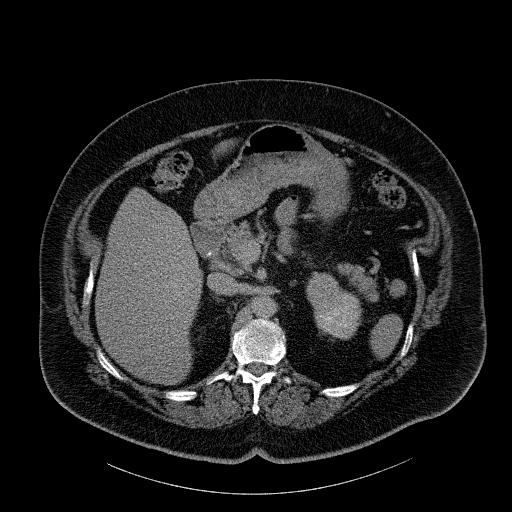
Picture 1: Contrast-enhanced CT (delayed phase), axial slice, soft-tissue window (W 360, L 60).
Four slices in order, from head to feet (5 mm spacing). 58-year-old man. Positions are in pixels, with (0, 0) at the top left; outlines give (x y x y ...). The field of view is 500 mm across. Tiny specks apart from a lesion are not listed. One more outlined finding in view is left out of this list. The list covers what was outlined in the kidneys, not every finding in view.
A left renal mass is seen (42 mm in long axis); outline (314 272 332 275 342 292 342 299 340 303 327 312 315 312 307 299 306 290 308 280). Left kidney: outline (342 289 358 297 362 310 359 325 355 333 348 339 340 339 321 332 313 315 314 311 326 313 337 306 343 299).
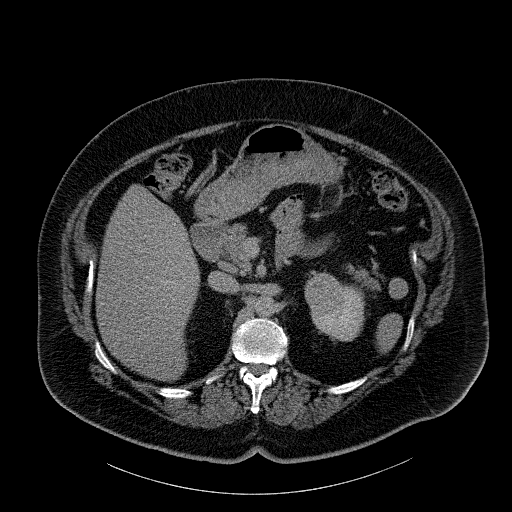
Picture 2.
The picture shows a left renal mass, 44 × 40 mm; outline (325 272 332 275 342 286 344 301 335 312 317 316 311 312 304 295 304 287 307 280 314 274). The picture shows the left kidney, outline (340 282 353 284 364 293 365 319 362 329 349 341 332 339 320 332 310 314 310 311 314 316 322 317 339 309 345 300).
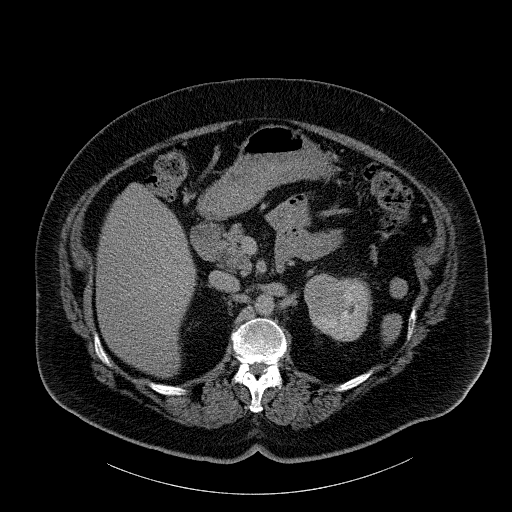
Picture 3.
The picture shows a left renal mass, 46 mm in long axis; outline (323 273 335 277 345 290 345 302 342 311 334 316 310 316 309 308 304 299 303 291 307 281 316 275). Left kidney: outline (336 278 362 278 369 286 372 301 365 330 352 341 333 339 320 332 310 318 334 317 342 311 346 290).
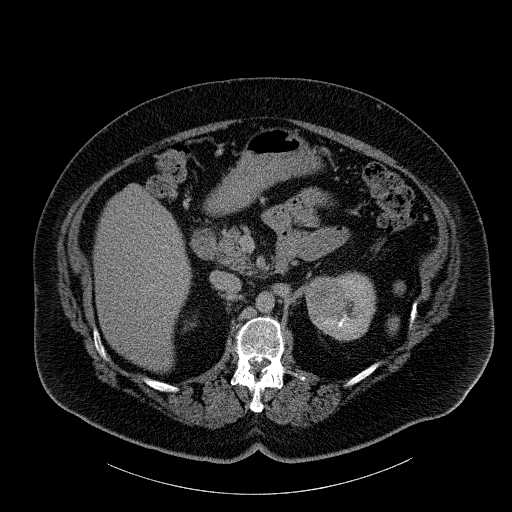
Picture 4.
A left renal mass is seen (45 mm in long axis); outline (324 275 333 277 345 291 345 306 342 312 333 317 315 319 310 316 304 292 306 286 315 277). The left kidney is seen; outline (347 271 355 271 365 274 372 282 375 291 375 312 368 329 362 336 340 341 318 329 310 318 326 320 342 312 346 306 346 291 334 277).
Tissue diagnosis of the left renal mass: clear cell RCC.